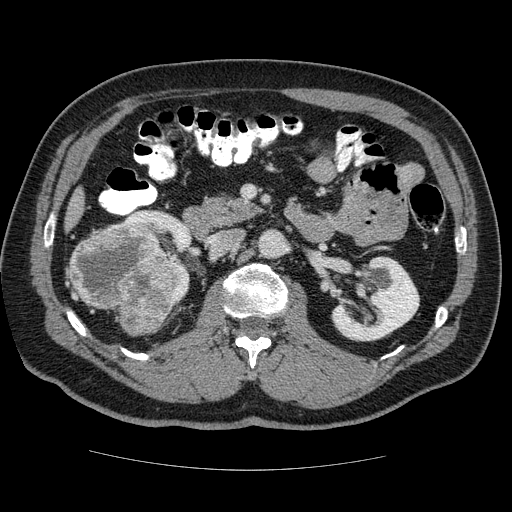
Venous-phase CT, axial slice, soft-tissue window.
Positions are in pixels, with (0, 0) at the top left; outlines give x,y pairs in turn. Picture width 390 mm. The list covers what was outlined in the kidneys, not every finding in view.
- Right renal mass: 9.1 × 7.6 cm; outline (129,221,147,226,157,237,177,282,175,302,157,332,129,335,117,320,116,311,88,305,71,287,66,271,72,252,80,240,96,229)
- Right kidney: outline (153,210,169,214,185,224,191,235,187,252,179,255,183,260,186,257,188,288,175,303,178,280,163,245,148,226,125,220,138,211)
- Left kidney: outline (373,258,390,258,405,269,415,286,419,299,415,314,403,326,376,340,356,341,344,336,332,318,332,312,339,304,338,298,342,296,351,300,353,305,350,308,355,319,360,320,362,315,358,307,361,307,372,315,371,322,374,322,377,315,368,299,372,289,363,284,362,274)
- Edge of the cyst in the middle part of the left kidney: 2.0 × 1.6 cm; outline (379,268,386,269,392,281,391,285,385,288,374,287,367,278,370,270)
Tissue diagnosis of the right renal mass: clear cell RCC.